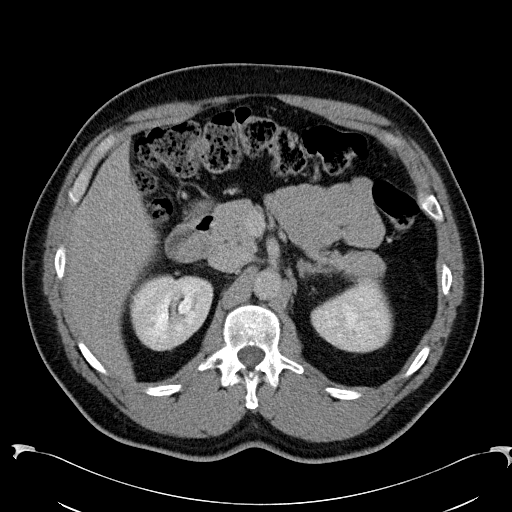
Picture 1: Axial slice of a contrast-enhanced CT, soft-tissue window (W 350, L 50).
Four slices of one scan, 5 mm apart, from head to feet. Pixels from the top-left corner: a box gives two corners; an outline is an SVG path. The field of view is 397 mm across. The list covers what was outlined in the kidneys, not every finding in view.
- Right kidney: 72 × 58 mm, about 125 HU; outline M167 274L176 279L195 276L210 281L213 288L210 308L200 328L188 339L170 350L159 351L150 349L137 339L133 330L129 306L133 291L141 281Z
- Left kidney: 66 × 58 mm, mean 120 HU; outline M357 281H378L382 285L393 318L391 336L383 346L367 352L347 351L323 339L311 323V311Z
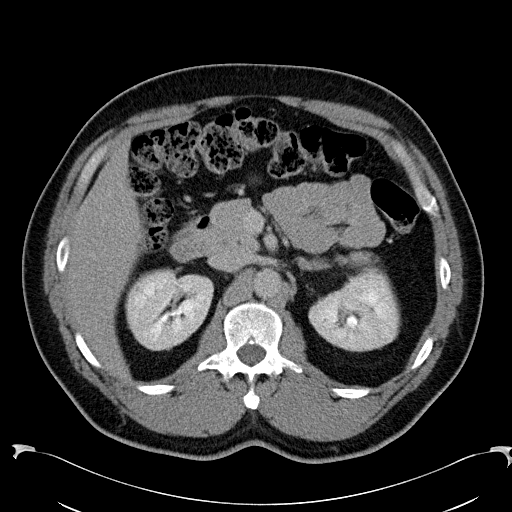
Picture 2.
- Right kidney: 76 × 62 mm, averaging 120 HU; outline M168 268L177 271V277L196 274L210 278L214 289L209 309L202 324L188 339L167 350H152L133 337L126 319L125 300L130 286L141 274Z
- Left kidney: 72 × 65 mm, mean 120 HU; outline M366 268H377L386 274L397 298L400 323L396 339L379 348L351 351L319 336L308 315L312 303L340 288L350 275Z
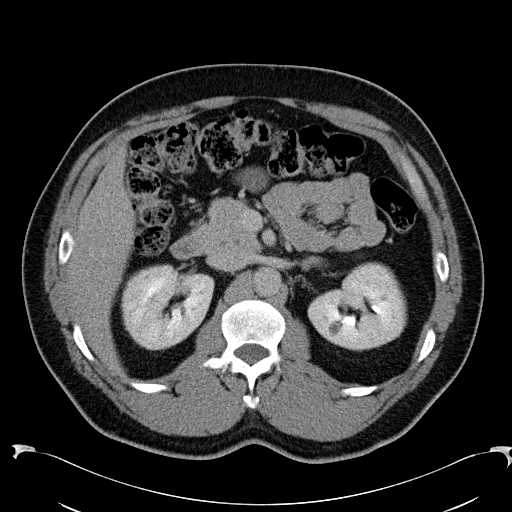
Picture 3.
- Right kidney: 79 mm in long axis, averaging 120 HU; outline M168 264L178 269L180 273H200L212 277L214 281V288L208 310L200 324L185 339L164 349L151 350L138 344L126 330L122 317L121 299L125 284L133 273L150 266Z
- Left kidney: 77 × 69 mm, about 125 HU; outline M366 262L381 263L392 270L405 302V324L398 337L377 347L362 350L348 349L324 339L312 326L308 316V309L313 299L320 294L339 287L346 274L356 266Z
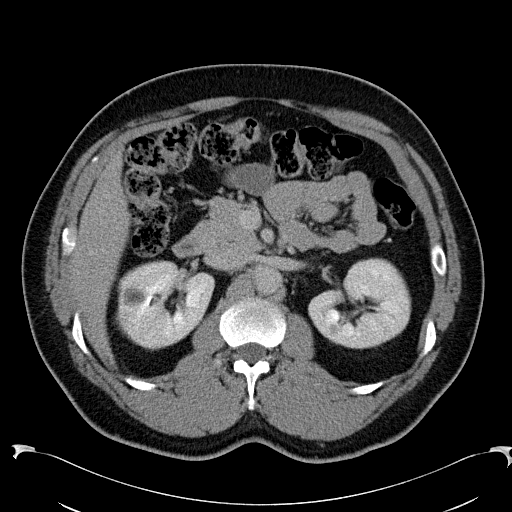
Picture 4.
- Edge of the tumor in the middle part of the right kidney (part 1 of 2): 10 × 7 mm; box x1=116 y1=315 x2=125 y2=327
- Edge of the tumor in the middle part of the right kidney (part 2 of 2): 18 × 15 mm; outline M133 287L141 289L146 297L142 303L131 306L124 303V292L126 288Z
- Right kidney: 83 × 67 mm; outline M165 260L174 262L178 268L212 275L214 288L208 306L200 322L185 338L164 347L149 349L133 342L120 330L118 324L122 328L126 320L119 314L116 317L118 284L121 277L133 267L148 262Z
- Left kidney: 80 × 69 mm; outline M369 258L385 259L400 272L410 297L409 318L404 328L395 337L365 348L346 347L323 336L309 315L308 307L311 298L335 288V282L341 283L349 268L357 261Z